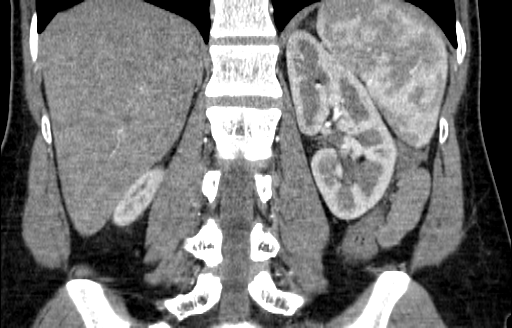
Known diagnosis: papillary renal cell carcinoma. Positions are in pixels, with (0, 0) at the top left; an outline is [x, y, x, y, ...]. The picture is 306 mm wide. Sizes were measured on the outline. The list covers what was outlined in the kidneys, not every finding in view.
The right kidney is seen; outline [155, 165, 161, 165, 165, 173, 162, 182, 141, 217, 130, 225, 120, 227, 114, 225, 112, 219, 114, 207, 125, 190]. Left kidney: outline [295, 31, 310, 33, 337, 62, 352, 71, 373, 103, 397, 151, 387, 187, 372, 208, 357, 218, 339, 218, 331, 212, 312, 174, 311, 162, 319, 149, 320, 134, 309, 135, 301, 131, 287, 72, 287, 41].
Coronal reformat of a contrast-enhanced CT (arterial phase), soft-tissue window (W 350, L 50).